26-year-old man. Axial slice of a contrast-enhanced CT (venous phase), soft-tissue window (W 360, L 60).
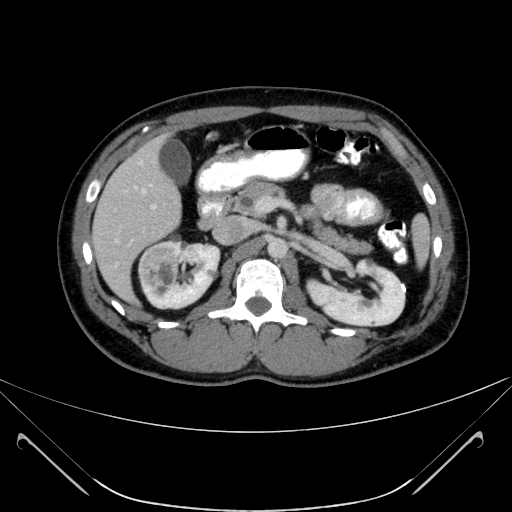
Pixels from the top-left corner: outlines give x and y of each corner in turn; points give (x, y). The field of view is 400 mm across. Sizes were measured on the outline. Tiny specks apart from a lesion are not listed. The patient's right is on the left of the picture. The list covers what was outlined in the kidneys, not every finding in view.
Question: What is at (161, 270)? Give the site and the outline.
Answer: Mass in the upper pole of the right kidney, 3.5 × 3.4 cm, averaging 90 HU; <outline>161 247 175 252 178 257 177 279 165 290 152 288 144 284 138 276 139 260 143 252 150 248</outline>.
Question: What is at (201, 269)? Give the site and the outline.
Answer: Right kidney; <outline>168 240 174 243 181 241 181 250 186 247 186 243 217 246 220 253 217 272 207 271 214 278 200 299 178 309 161 309 146 299 139 279 152 289 165 291 176 282 181 270 175 252 161 246 149 247</outline>.
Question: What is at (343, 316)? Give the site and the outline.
Answer: Left kidney, averaging 155 HU; <outline>365 259 367 265 370 267 373 263 391 271 403 283 405 288 404 305 400 315 391 323 374 326 343 323 327 316 321 307 311 299 306 288 307 281 314 279 348 290 359 289 363 296 371 300 377 295 370 285 372 277 352 276 357 263</outline>.
Pathology of the mass in the upper pole of the right kidney: clear cell renal cell carcinoma.